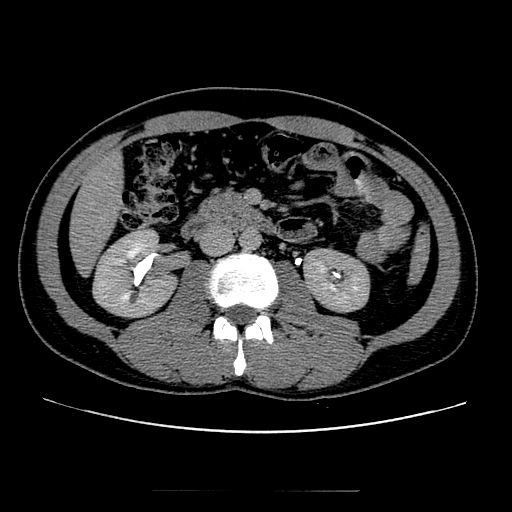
Picture 1: Delayed-phase CT, axial slice, soft-tissue window.
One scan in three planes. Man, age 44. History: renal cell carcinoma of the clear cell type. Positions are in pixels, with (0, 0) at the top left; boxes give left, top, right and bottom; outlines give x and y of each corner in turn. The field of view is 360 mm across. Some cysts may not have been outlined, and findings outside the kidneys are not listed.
[{"finding": "cyst in the middle part of the right kidney", "details": "7 mm in long axis", "box": "<box>129 294 137 302</box>"}, {"finding": "right kidney", "details": "67 × 58 mm", "outline": "<outline>135 229 154 229 158 234 162 254 177 277 177 285 171 298 154 313 133 318 114 315 99 306 93 297 92 285 98 260 109 245</outline>"}, {"finding": "left kidney", "details": "55 × 42 mm", "outline": "<outline>318 247 328 247 362 262 368 272 370 283 368 299 366 304 361 308 346 313 338 313 322 306 312 295 305 284 303 262 305 254</outline>"}]
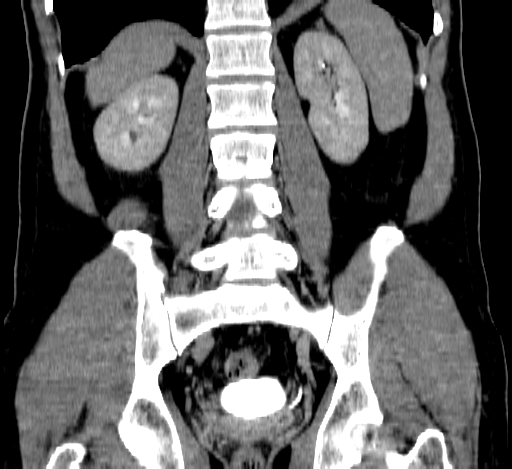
Picture 2: Coronal reformat of a contrast-enhanced CT (delayed phase), soft-tissue window (W 300, L 70).
[{"finding": "cyst in the middle part of the right kidney", "details": "7 × 6 mm", "box": "<box>130 132 137 141</box>"}, {"finding": "right kidney", "details": "77 × 52 mm", "outline": "<outline>151 75 168 75 176 82 178 105 164 151 138 173 113 169 102 161 95 145 93 129 99 114 118 93 133 82</outline>"}, {"finding": "left kidney", "details": "99 × 46 mm", "outline": "<outline>311 28 320 31 324 29 340 39 365 85 368 141 353 162 334 162 322 151 307 120 309 104 300 96 294 81 294 46 299 36</outline>"}]
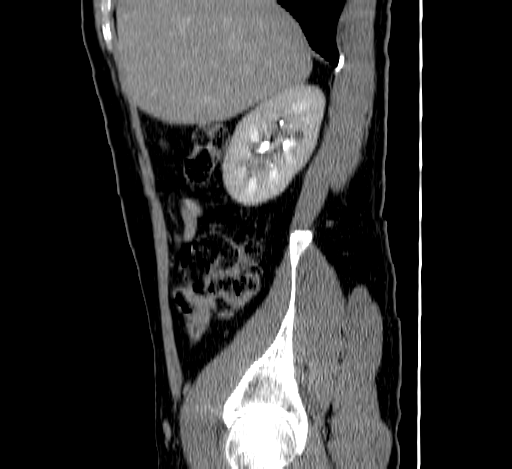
Picture 3: Sagittal reformat of a contrast-enhanced CT (delayed phase), soft-tissue window.
[{"finding": "edge of the right renal mass", "details": "16 × 10 mm", "outline": "<outline>256 160 272 160 273 169 268 173 257 173 253 169 253 163</outline>"}, {"finding": "right kidney", "details": "100 × 56 mm", "outline": "<outline>301 82 318 86 325 99 323 115 314 151 302 170 295 175 281 194 260 205 242 205 228 194 223 183 221 168 225 150 238 122 262 100 270 98 281 89</outline>"}, {"finding": "cyst in the middle part of the right kidney", "details": "7 mm in long axis", "box": "<box>294 131 302 140</box>"}]
In three dimensions the cyst in the middle part of the right kidney is 7 × 5 mm across and 8 mm from top to bottom, with a volume near 0.1 mL.